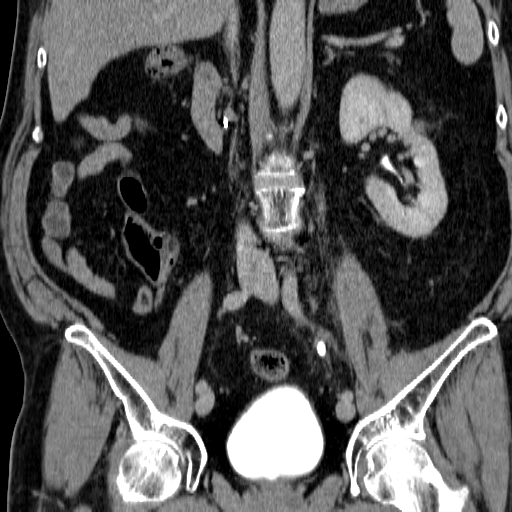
TECHNIQUE: Coronal reformat of a delayed-phase CT, soft-tissue window.
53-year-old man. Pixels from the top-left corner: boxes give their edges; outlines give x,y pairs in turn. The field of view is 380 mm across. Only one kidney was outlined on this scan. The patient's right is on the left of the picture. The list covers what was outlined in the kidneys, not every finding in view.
FINDINGS:
1. The left kidney (part 1 of 2) is seen (6 × 5 mm); box (left=363, top=143, right=369, bottom=149).
2. Left kidney (part 2 of 2): outline (359,73,377,78,386,88,402,95,411,110,411,120,409,123,411,129,417,134,425,135,435,146,448,200,443,218,435,229,426,236,412,239,386,225,379,218,366,193,366,178,370,175,375,175,393,186,398,199,404,205,409,202,405,197,409,194,412,197,415,196,419,189,416,186,404,187,396,175,392,174,388,170,383,169,379,164,383,154,387,154,395,169,405,167,410,170,416,179,415,167,411,159,404,158,400,161,397,158,397,154,403,152,406,149,402,142,397,139,393,142,388,142,382,136,376,138,373,141,366,137,358,142,346,142,343,139,340,127,341,97,343,89,348,81).